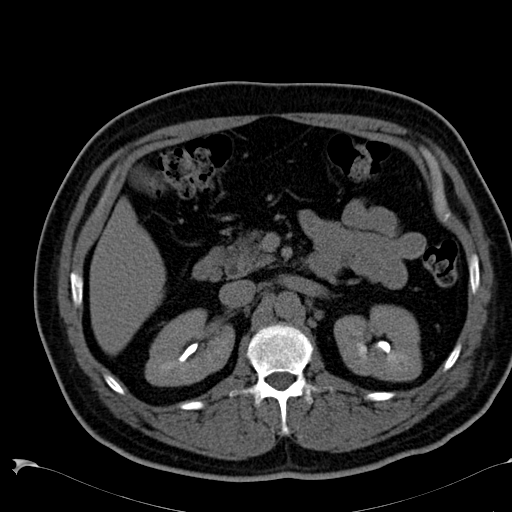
TECHNIQUE: Axial slice of a contrast-enhanced CT (delayed phase), soft-tissue window (W 450, L 110).
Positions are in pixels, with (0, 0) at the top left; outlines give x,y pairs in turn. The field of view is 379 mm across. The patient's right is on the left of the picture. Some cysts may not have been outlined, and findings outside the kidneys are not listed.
FINDINGS:
1. Right kidney: 75 mm in long axis; outline (202,308,207,311,207,322,217,317,232,326,233,347,221,369,187,385,159,386,146,379,145,367,151,344,163,325,177,315).
2. Left kidney: 74 × 59 mm; outline (379,304,394,305,406,309,413,315,419,331,418,347,421,368,419,374,406,381,391,381,355,373,344,364,339,353,333,332,335,320,351,314,362,315,368,319,371,308).